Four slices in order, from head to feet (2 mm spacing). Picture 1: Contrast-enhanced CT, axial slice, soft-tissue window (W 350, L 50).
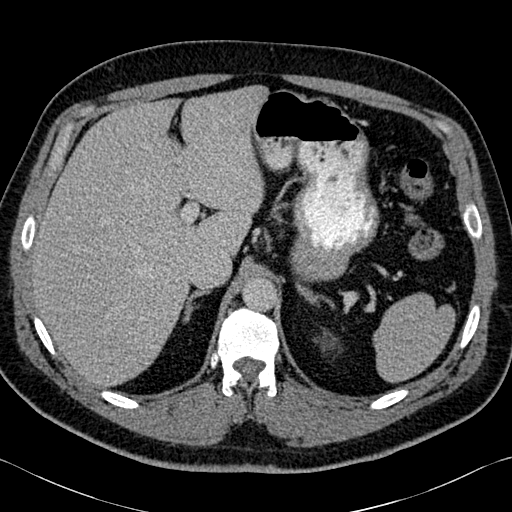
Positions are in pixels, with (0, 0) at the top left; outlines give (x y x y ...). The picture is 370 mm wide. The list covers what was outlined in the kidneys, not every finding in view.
The picture shows the left kidney, outline (324 331 327 331 337 339 333 349 323 351 319 342 317 343 313 339 315 337 322 336).
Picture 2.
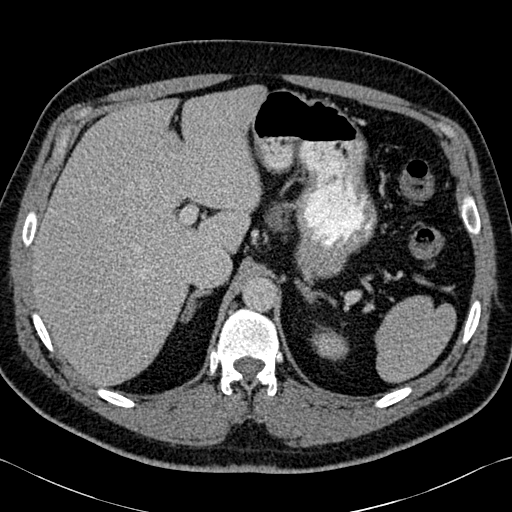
The left kidney is seen (28 mm in long axis); outline (322 328 329 329 343 337 348 350 343 357 333 359 323 357 320 355 312 343 311 338 313 333 321 332).
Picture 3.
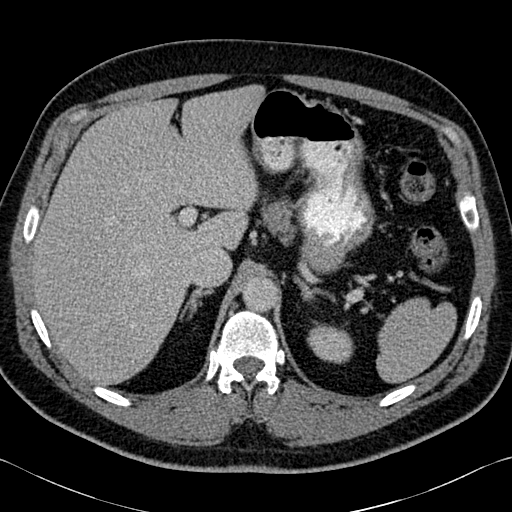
The left kidney is seen (36 × 27 mm); outline (317 323 344 330 351 338 353 346 348 360 337 363 322 359 315 354 307 340 310 329).
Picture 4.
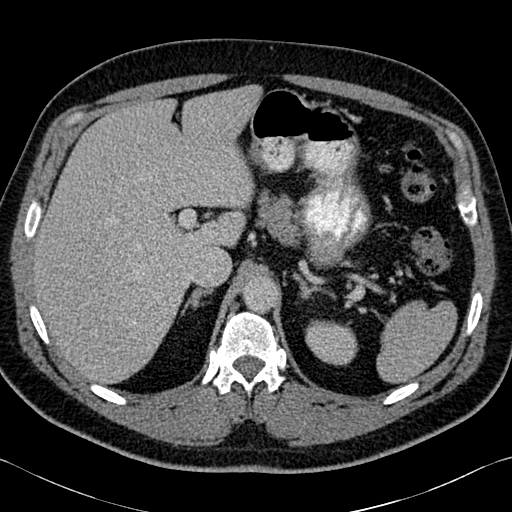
The left kidney is seen (42 × 32 mm); outline (310 320 332 321 347 325 352 329 357 342 357 350 350 362 346 364 329 363 312 353 305 339 305 329).